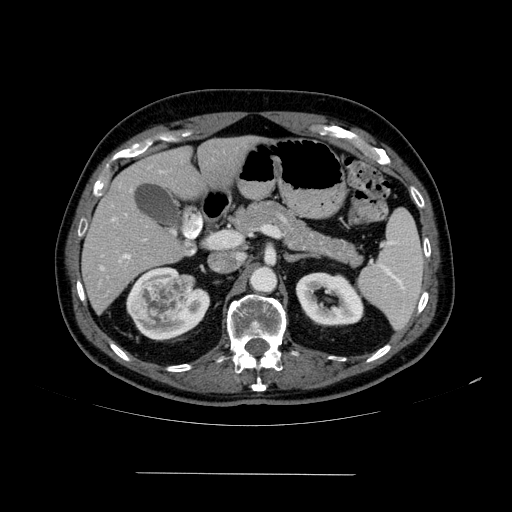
Contrast-enhanced CT, axial slice, soft-tissue window.
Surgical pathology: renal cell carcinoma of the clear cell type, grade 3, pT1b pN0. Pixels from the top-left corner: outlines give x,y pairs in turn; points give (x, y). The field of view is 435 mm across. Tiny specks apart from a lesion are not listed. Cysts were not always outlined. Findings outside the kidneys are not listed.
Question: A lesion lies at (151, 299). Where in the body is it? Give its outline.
Answer: Tumor in the right kidney, 55 × 41 mm; outline (156,278,179,279,186,288,175,320,160,325,151,325,135,320,127,313,127,298,132,289,140,284).
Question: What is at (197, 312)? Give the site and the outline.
Answer: Right kidney; outline (155,268,175,268,180,274,189,275,195,286,207,291,209,304,204,316,194,327,181,335,155,340,142,335,132,319,152,326,161,326,175,320,183,304,182,299,186,286,179,278,156,277,140,284,127,297,133,283,147,271).
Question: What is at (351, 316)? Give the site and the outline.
Answer: Left kidney, 62 × 46 mm; outline (314,273,342,275,361,300,363,311,361,318,347,324,329,325,315,322,306,315,299,302,296,291,298,281,305,275).